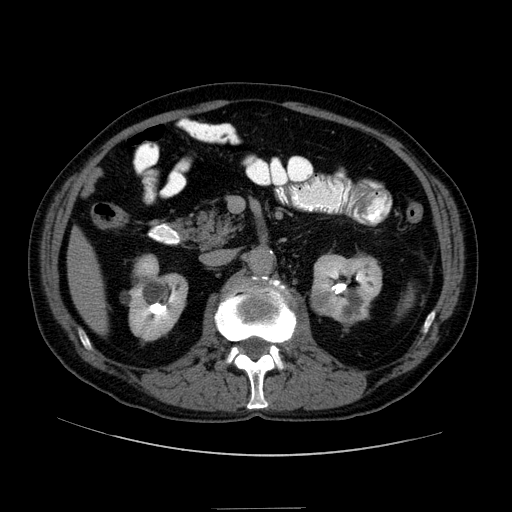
Picture 1: Contrast-enhanced CT, axial slice, soft-tissue window (W 450, L 110).
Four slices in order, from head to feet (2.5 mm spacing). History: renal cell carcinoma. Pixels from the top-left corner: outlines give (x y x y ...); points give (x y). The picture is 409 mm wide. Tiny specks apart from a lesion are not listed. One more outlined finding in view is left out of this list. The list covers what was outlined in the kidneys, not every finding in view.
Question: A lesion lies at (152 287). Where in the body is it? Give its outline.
Answer: Right renal cyst (no. 1), 2.1 cm in long axis; outline (146 280 153 280 166 285 167 292 164 299 151 303 146 302 142 292).
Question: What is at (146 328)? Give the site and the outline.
Answer: Right kidney, 7.2 × 4.8 cm; outline (149 253 158 259 160 274 168 272 180 274 187 282 186 304 172 330 153 341 145 342 131 333 129 326 128 306 132 298 128 291 131 285 133 260 141 254).
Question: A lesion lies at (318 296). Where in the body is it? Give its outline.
Answer: Edge of the mass in the upper pole of the left kidney, 2.1 × 1.8 cm; outline (316 290 326 291 330 293 331 306 330 312 326 314 316 313 311 306 311 294).
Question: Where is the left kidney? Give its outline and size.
Answer: Outline (329 253 348 258 361 253 376 258 382 271 382 284 372 303 369 318 353 324 350 320 352 315 359 314 360 298 353 292 348 294 347 303 341 308 342 324 326 315 332 307 330 292 317 289 311 292 314 265 318 257), 6.4 cm in long axis.
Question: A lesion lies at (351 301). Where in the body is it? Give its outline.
Answer: Cyst in the left kidney, 3.1 × 1.4 cm; outline (353 293 360 300 359 313 352 315 350 319 353 323 346 330 343 324 342 309 348 303 348 294).
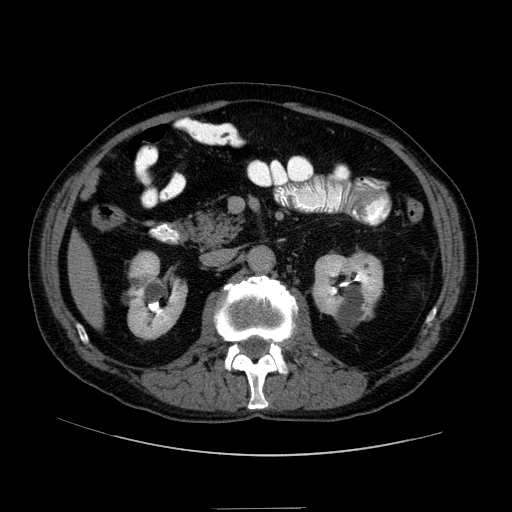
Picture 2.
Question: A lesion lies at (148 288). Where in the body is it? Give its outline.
Answer: Right renal cyst (no. 1), 1.9 × 1.5 cm; outline (156 282 164 285 166 288 166 295 159 299 153 301 148 301 145 300 144 297 144 288 146 284 149 283).
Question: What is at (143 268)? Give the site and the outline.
Answer: Right kidney, 7.3 × 4.9 cm; outline (142 250 151 251 159 256 159 277 168 269 172 269 176 275 185 280 188 289 185 305 176 323 170 330 152 340 143 340 135 336 127 322 128 305 132 298 126 291 130 285 127 272 133 256).
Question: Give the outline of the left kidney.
Answer: Outline (359 250 373 254 379 259 383 270 383 289 376 302 373 318 359 322 364 312 361 308 361 293 355 289 347 291 345 299 337 308 334 318 319 312 312 294 315 280 314 268 319 256 331 253 348 256), 6.5 × 6.3 cm.
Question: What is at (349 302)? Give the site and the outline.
Answer: Cyst or adjoining cysts in the left kidney, 3.5 × 2.0 cm; outline (356 290 360 293 360 308 363 313 352 331 344 331 338 326 335 315 337 307 345 298 347 291).
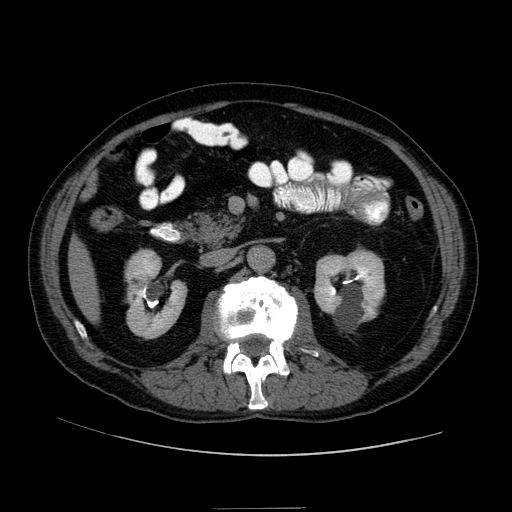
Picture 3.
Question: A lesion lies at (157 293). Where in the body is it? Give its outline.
Answer: Right renal cyst (no. 1), 1.7 × 1.4 cm; outline (150 283 159 283 164 288 164 292 157 299 149 299 146 297 146 287).
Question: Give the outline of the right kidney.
Answer: Outline (144 248 152 249 161 258 158 277 168 269 173 269 174 271 173 278 185 282 188 289 185 303 176 322 170 330 152 339 144 339 134 335 126 322 129 305 126 295 127 286 124 280 124 266 131 254), 7.3 cm in long axis.
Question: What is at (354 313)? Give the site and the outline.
Answer: Cyst or adjoining cysts in the left kidney, 3.7 × 2.3 cm; outline (349 288 360 291 363 313 357 328 352 332 339 331 332 316 342 299 344 291).
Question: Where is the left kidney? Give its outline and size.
Answer: Outline (357 248 362 248 381 257 384 268 385 293 375 318 359 324 364 311 361 304 362 294 356 288 349 287 344 291 341 301 331 315 319 309 313 289 315 265 319 257 328 254 345 255), 6.6 × 6.4 cm.
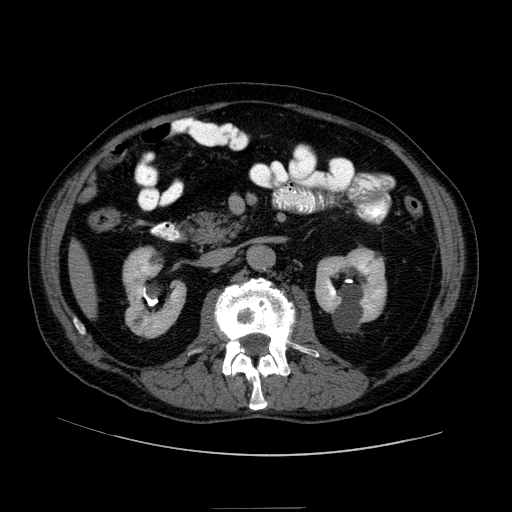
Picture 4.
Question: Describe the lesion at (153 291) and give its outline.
Answer: Edge of the right renal cyst (no. 1), 1.3 × 1.1 cm; outline (155 284 161 287 161 290 159 294 151 297 147 294 146 289 148 285).
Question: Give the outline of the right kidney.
Answer: Outline (146 245 156 250 148 257 148 263 162 265 158 275 146 282 147 295 152 298 158 295 156 309 161 307 172 280 180 279 186 287 185 302 176 322 166 332 152 338 132 333 125 324 124 316 129 303 122 282 122 266 131 250).
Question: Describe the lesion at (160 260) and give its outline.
Answer: Outer part of the right renal cyst (no. 2), 1.4 cm in long axis; outline (157 251 161 252 163 259 162 264 152 265 148 263 148 258 152 253).
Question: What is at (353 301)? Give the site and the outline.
Answer: Cyst or adjoining cysts in the left kidney, 3.7 × 2.4 cm; outline (352 288 358 289 361 295 359 301 362 309 358 330 339 331 335 328 331 315 341 302 344 293 352 293).
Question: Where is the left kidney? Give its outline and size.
Answer: Outline (361 246 376 251 373 255 376 258 381 255 384 257 387 295 382 313 376 319 363 323 360 326 363 313 360 290 352 287 351 293 344 293 341 302 330 314 321 309 315 298 315 274 317 264 322 258 345 255), 6.5 × 6.2 cm.